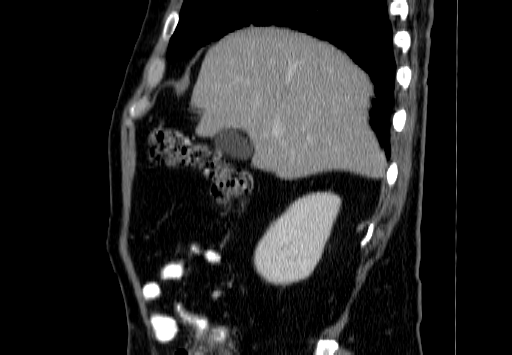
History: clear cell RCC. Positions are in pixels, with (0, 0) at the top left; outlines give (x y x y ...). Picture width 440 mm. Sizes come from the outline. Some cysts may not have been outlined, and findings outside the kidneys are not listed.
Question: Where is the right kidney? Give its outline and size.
Answer: Outline (308 192 334 192 339 195 341 202 323 252 310 275 283 286 265 281 255 267 254 254 258 242 271 221 278 217 292 201), 98 × 54 mm.
Venous-phase CT, sagittal reformat, soft-tissue window (W 400, L 90).